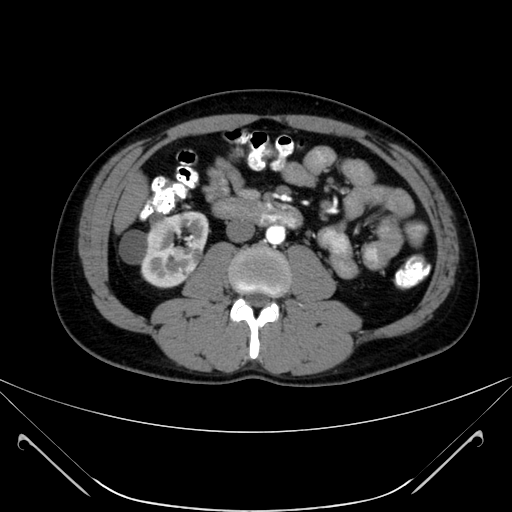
Picture 1: Axial slice of an arterial-phase CT, soft-tissue window, mean of 3 thin slices.
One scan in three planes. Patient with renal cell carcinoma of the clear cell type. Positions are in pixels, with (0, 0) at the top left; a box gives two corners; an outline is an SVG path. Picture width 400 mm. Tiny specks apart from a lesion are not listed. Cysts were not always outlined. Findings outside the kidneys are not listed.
Cyst in the right kidney (no. 1): 27 × 22 mm; outline M132 230L141 231L146 233L147 237L148 246L146 254L139 263H130L123 259L119 251V246L124 234Z. Right kidney: 69 mm in long axis; outline M185 211L203 213L208 231L203 251L195 248L191 253L193 261L198 263L182 282L171 287H158L147 281L141 274L139 264L148 251L146 233L151 226L164 217Z.
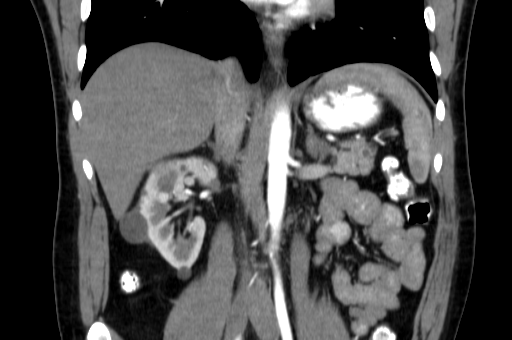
Picture 2: Coronal reformat of an arterial-phase CT, soft-tissue window (W 350, L 50).
A cyst in the right kidney (no. 1) is seen (29 mm in long axis); outline M135 207H138L141 214L147 222L148 238L147 241H128L121 232L120 222L121 218Z. Edge of the mass in the upper pole of the right kidney: 10 mm in long axis; box x1=153 y1=161 x2=164 y2=169. The picture shows the right kidney, outline M175 157H202L211 161L216 170V178L210 180L208 187L196 182L190 187L197 194L204 191L203 198L196 195L191 198L194 206L199 208H194L192 215H199L204 219L203 242L191 267L182 265L177 269L148 241V222L137 204L140 196L146 193L142 188L151 169L161 168L164 161Z. The picture shows a cyst in the right kidney (no. 2), 9 mm in long axis; box x1=209 y1=179 x2=219 y2=189.
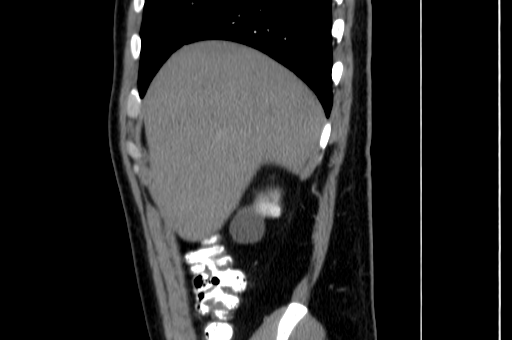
Picture 3: Sagittal reformat of an arterial-phase CT, soft-tissue window (W 350, L 50).
The picture shows a cyst in the right kidney (no. 1), 29 × 27 mm; outline M248 207L251 208L263 220V232L261 237L256 241H235L230 233V224L234 216L241 208Z. Right kidney: 28 mm in long axis; outline M268 187L280 188L282 192L281 212L275 218L263 219L250 207L256 192Z.
Over the whole scan the cyst in the right kidney (no. 1) measures 27 × 23 × 28 mm (long axis, short axis, height), about 8.8 mL.